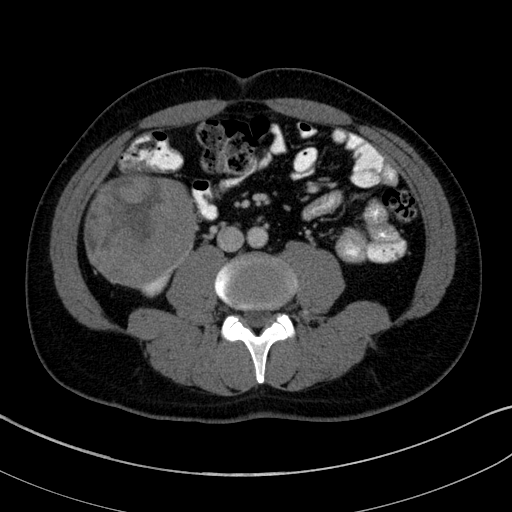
TECHNIQUE: Contrast-enhanced CT (venous phase), axial slice, soft-tissue window (W 450, L 110), mean of 3 thin slices.
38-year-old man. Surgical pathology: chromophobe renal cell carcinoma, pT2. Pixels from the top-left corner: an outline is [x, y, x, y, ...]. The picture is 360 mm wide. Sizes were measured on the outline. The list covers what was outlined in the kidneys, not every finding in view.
FINDINGS:
1. The picture shows a mass in the right kidney, 86 mm in long axis, mean 65 HU; outline [129, 175, 178, 181, 191, 197, 197, 228, 189, 253, 174, 270, 139, 288, 109, 282, 88, 259, 84, 241, 86, 214, 97, 190, 103, 183].
2. The picture shows the right kidney, mean 150 HU; outline [172, 271, 169, 281, 164, 288, 154, 297, 147, 297, 139, 289].